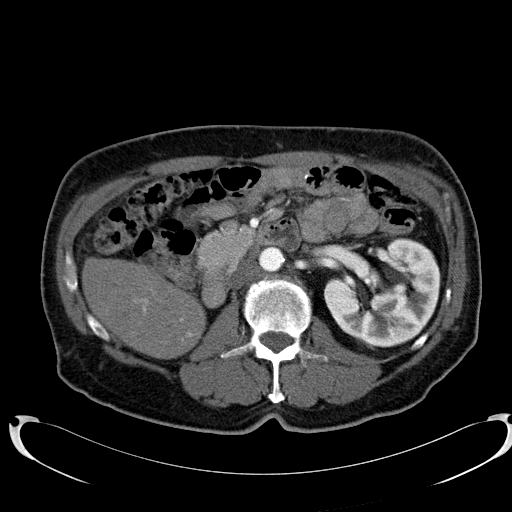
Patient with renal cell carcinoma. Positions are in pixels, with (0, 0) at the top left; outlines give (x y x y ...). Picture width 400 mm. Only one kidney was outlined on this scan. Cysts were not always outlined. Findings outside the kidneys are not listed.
The picture shows the left kidney, 94 × 69 mm; outline (397 238 416 241 432 252 440 274 435 308 420 333 405 342 382 347 369 344 345 332 334 320 325 303 324 290 326 281 333 277 351 276 356 282 362 283 368 299 370 299 372 292 358 275 363 275 372 268 385 284 393 284 384 271 386 264 380 258 388 243).
Contrast-enhanced CT (arterial phase), axial slice, soft-tissue window (W 400, L 90).